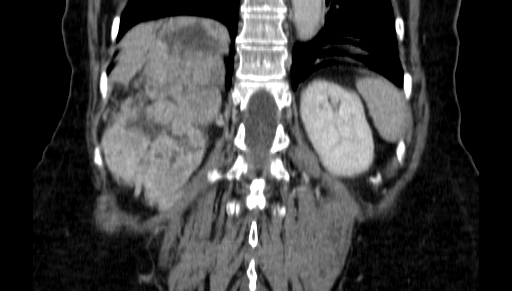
Contrast-enhanced CT (delayed phase), coronal reformat, soft-tissue window.
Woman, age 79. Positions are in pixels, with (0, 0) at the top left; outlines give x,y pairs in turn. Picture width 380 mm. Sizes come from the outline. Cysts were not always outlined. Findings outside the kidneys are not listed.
[{"finding": "mass in the right kidney", "details": "13.5 × 7.6 cm", "outline": "(185,26,199,28,209,35,223,40,226,44,225,52,221,55,223,77,219,91,219,113,203,129,206,146,200,163,185,185,166,205,161,205,149,201,144,195,141,184,128,185,119,183,115,179,106,163,102,138,105,128,115,121,121,111,134,103,138,105,149,102,144,87,147,81,146,72,149,61,164,52,165,33)"}, {"finding": "left kidney", "details": "7.9 × 4.7 cm", "outline": "(314,79,337,83,358,95,373,140,372,161,362,173,350,177,334,175,323,166,300,116,300,98,303,89)"}]
Pathology of the mass in the right kidney: renal cell carcinoma of the clear cell type.